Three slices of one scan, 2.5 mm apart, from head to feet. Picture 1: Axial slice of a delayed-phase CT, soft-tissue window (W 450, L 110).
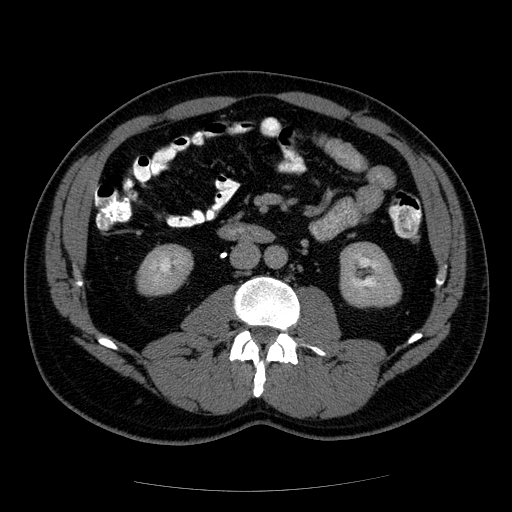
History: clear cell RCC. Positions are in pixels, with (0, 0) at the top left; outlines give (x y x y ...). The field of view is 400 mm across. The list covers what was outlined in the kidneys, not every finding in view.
- Right kidney: 5.3 cm in long axis, averaging 135 HU; outline (177 244 191 251 193 268 186 281 175 292 153 297 137 293 135 283 136 272 145 256 157 245)
- Left kidney: 6.0 × 4.9 cm, averaging 135 HU; outline (366 241 375 244 386 253 401 288 400 299 396 304 380 308 359 308 343 299 339 287 339 257 346 246)
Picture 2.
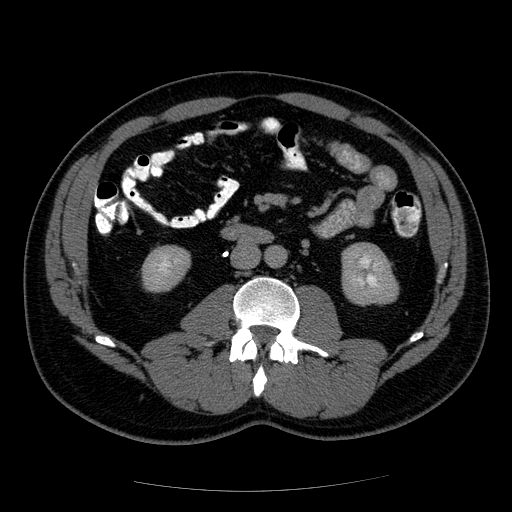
- Right kidney: 4.6 × 3.3 cm, averaging 135 HU; outline (174 245 189 252 191 262 190 266 175 287 168 291 159 293 146 291 142 287 140 273 141 268 145 258 151 251 158 246)
- Left kidney: 5.6 × 4.6 cm, mean 135 HU; outline (358 242 378 246 391 263 398 285 396 300 363 306 350 302 342 289 342 251)
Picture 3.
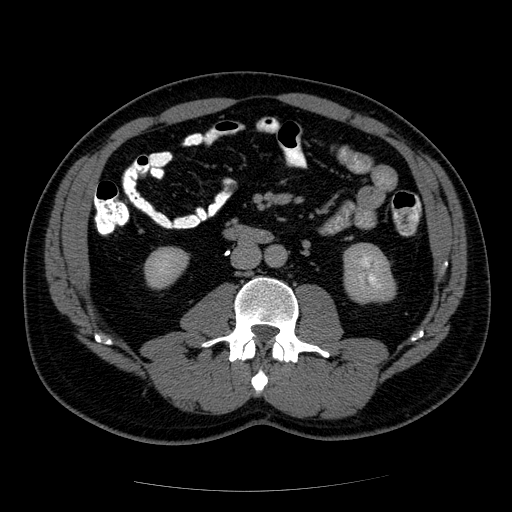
- Right kidney: 4.1 cm in long axis, mean 130 HU; outline (170 246 188 252 187 267 167 288 157 290 146 285 143 267 150 252 159 247)
- Left kidney: 5.4 × 4.2 cm, mean 135 HU; outline (362 242 370 243 384 254 390 263 391 274 396 283 396 295 393 299 362 304 349 298 343 283 343 255 350 245)